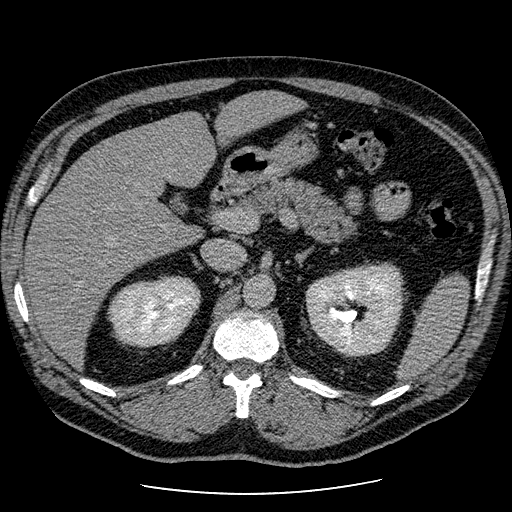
Picture 1: Axial slice of a delayed-phase CT, soft-tissue window.
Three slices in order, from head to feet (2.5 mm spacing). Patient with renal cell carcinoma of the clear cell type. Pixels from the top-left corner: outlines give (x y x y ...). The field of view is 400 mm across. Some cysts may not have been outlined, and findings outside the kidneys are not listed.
FINDINGS:
1. The picture shows the right kidney, 7.6 × 5.5 cm; outline (160 276 187 277 196 284 200 293 198 308 174 341 138 347 123 344 114 336 108 317 109 304 122 287 142 280 156 280).
2. The left kidney is seen (8.2 × 7.2 cm); outline (391 263 399 269 403 282 402 306 390 342 374 353 345 356 325 343 311 327 305 301 306 290 315 280 335 272 368 264).
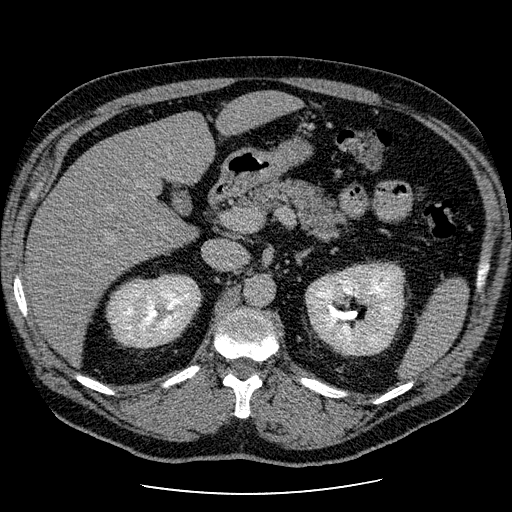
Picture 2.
FINDINGS:
1. The right kidney is seen (7.9 cm in long axis); outline (162 274 185 275 196 281 202 295 200 306 175 340 156 347 124 347 112 337 106 317 106 304 110 292 119 285 135 277 155 278).
2. The left kidney is seen (8.5 × 7.4 cm); outline (395 262 404 272 405 303 390 346 371 355 344 355 319 338 310 323 304 300 310 283 354 264).
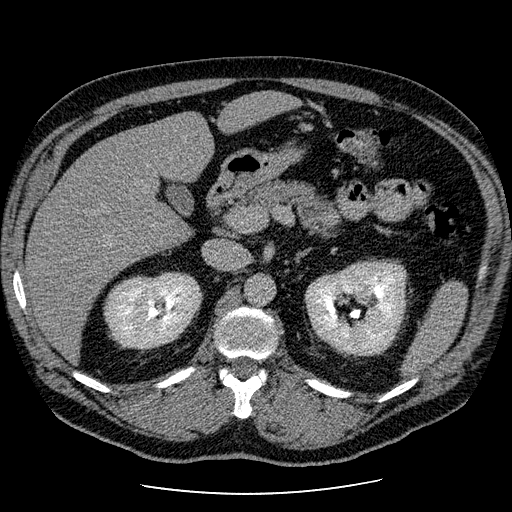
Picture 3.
FINDINGS:
1. The right kidney is seen (8.1 × 6.1 cm); outline (164 272 179 272 196 279 202 293 200 307 178 338 158 347 140 349 120 347 110 337 103 307 109 291 116 283 133 276 152 277).
2. Left kidney: 8.7 cm in long axis; outline (390 259 398 261 407 274 406 304 402 322 390 347 379 354 355 356 338 352 318 338 310 323 304 301 304 294 310 282 320 276 341 270 359 261).